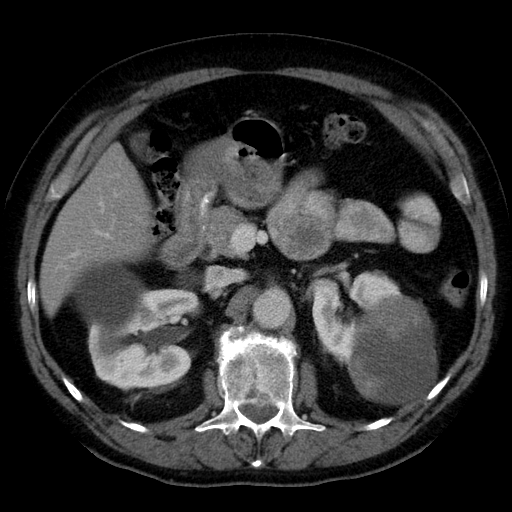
Picture 1: Axial slice of a venous-phase CT, soft-tissue window (W 450, L 110).
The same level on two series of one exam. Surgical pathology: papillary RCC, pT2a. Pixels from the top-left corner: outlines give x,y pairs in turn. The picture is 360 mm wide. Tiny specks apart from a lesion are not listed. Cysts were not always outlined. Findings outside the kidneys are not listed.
FINDINGS:
1. Right renal cyst (no. 1) (part 1 of 2): 5.3 cm in long axis, mean 15 HU; outline (114,262,124,263,128,270,138,276,146,289,137,313,125,325,110,334,102,333,97,324,86,323,71,293,82,271,94,264).
2. The picture shows a right renal cyst (no. 1) (part 2 of 2), 1.4 cm in long axis; outline (110,336,117,338,118,343,113,350,104,351,100,348,100,341,101,339,107,339).
3. The picture shows the right kidney, 9.1 × 5.8 cm; outline (178,288,196,293,199,311,193,317,186,316,190,331,177,343,191,355,190,367,182,377,157,386,119,388,97,378,87,346,88,327,97,325,103,334,116,332,137,313,143,294,147,289).
4. The picture shows a right renal cyst (no. 2), 2.0 × 1.5 cm, about 5 HU; outline (185,269,189,269,196,273,202,274,203,277,203,281,202,284,196,285,190,289,184,289,177,286,176,284,176,280,179,271).
5. The picture shows the left kidney (part 1 of 2), 6.4 cm in long axis; outline (320,278,336,279,343,310,350,307,354,314,357,315,353,322,350,351,346,365,339,363,323,347,312,319,314,286,316,280).
6. Left kidney (part 2 of 2): outline (366,271,380,273,394,280,401,293,383,295,362,311,350,299,339,279,352,279).
7. Left renal mass: 7.9 × 6.9 cm, about 45 HU; outline (392,294,409,296,420,301,426,308,433,324,437,366,435,381,427,394,413,402,402,404,377,402,360,395,347,366,355,318,368,306,383,296).
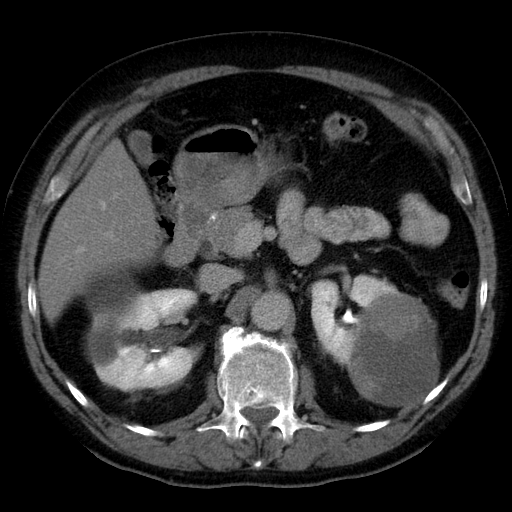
Picture 2: Axial slice of a contrast-enhanced CT (delayed phase), soft-tissue window (W 450, L 110).
FINDINGS:
1. The right kidney is seen (9.2 cm in long axis); outline (184,288,195,291,197,301,186,315,188,323,176,325,184,331,192,326,187,338,178,342,179,345,187,347,198,343,202,347,201,355,186,379,171,385,128,393,100,382,93,365,106,367,117,358,126,337,119,330,117,319,129,314,138,294,143,291).
2. The left kidney is seen; outline (342,274,352,277,369,274,385,278,398,290,384,290,375,294,358,311,345,367,340,366,325,354,317,339,310,316,311,284,319,278,335,280,340,289,340,277).
3. The picture shows a left renal mass, 8.3 × 6.6 cm, about 50 HU; outline (383,291,398,291,420,299,436,324,437,381,426,396,412,405,385,405,360,397,346,367,358,312,374,295).
The left renal mass measures 45 HU on picture 1 (venous phase) and 50 HU on picture 2 (delayed phase).